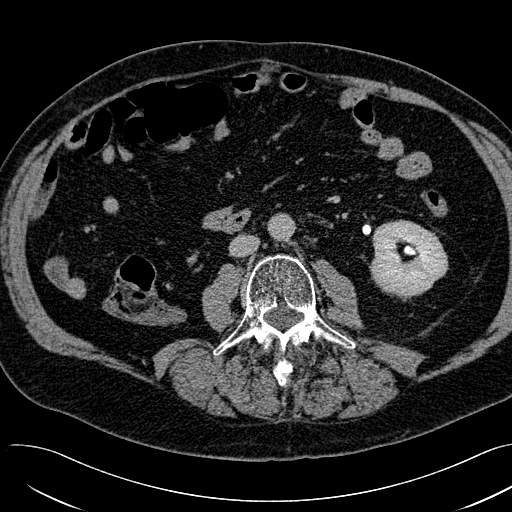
Picture 1: Delayed-phase CT, axial slice, soft-tissue window.
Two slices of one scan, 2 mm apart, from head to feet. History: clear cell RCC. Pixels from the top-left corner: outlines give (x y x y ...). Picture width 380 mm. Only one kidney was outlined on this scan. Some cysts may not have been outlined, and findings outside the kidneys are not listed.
FINDINGS: The left kidney is seen (6.2 cm in long axis); outline (400 219 411 221 435 233 448 262 445 275 432 286 408 297 400 297 382 291 372 278 370 269 374 258 372 237 374 230 384 223).
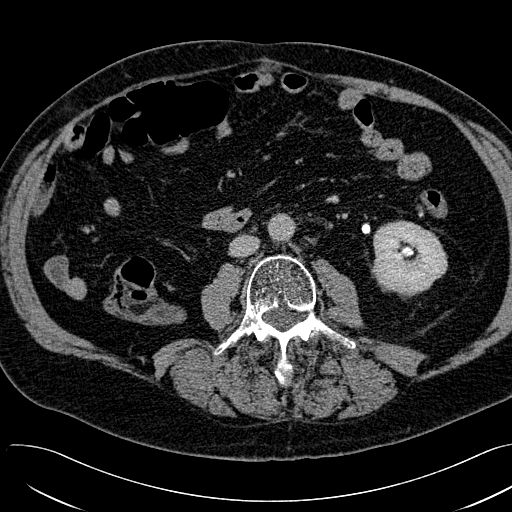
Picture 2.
FINDINGS: The picture shows the left kidney, 6.1 × 5.5 cm; outline (398 220 410 221 434 232 447 256 445 274 427 289 410 296 383 290 371 272 375 258 374 233 381 225).